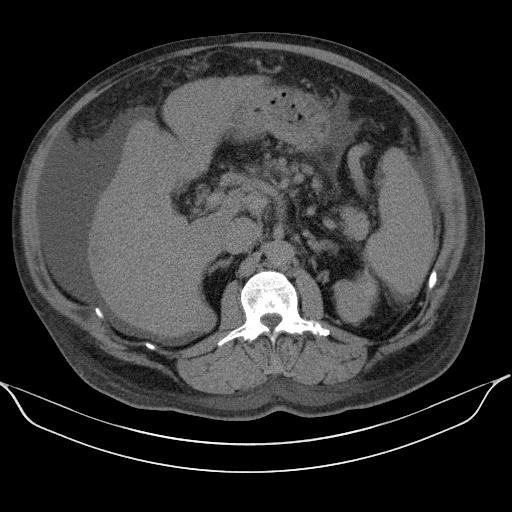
Delayed-phase CT, axial slice, soft-tissue window (W 360, L 60).
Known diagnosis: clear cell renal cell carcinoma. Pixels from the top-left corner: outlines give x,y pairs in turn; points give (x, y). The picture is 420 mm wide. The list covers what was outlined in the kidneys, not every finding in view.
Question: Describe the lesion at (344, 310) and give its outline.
Answer: Tumor in the upper pole of the left kidney, 4.0 × 3.3 cm, averaging 45 HU; outline (340,280,347,280,362,284,367,287,368,292,373,296,374,301,371,306,371,313,356,325,345,322,336,312,333,288).
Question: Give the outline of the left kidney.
Answer: Outline (365,269,377,279,379,287,378,298,372,308,374,301,374,296,368,291,367,287,360,283,349,280,353,278,357,272), averaging 40 HU.